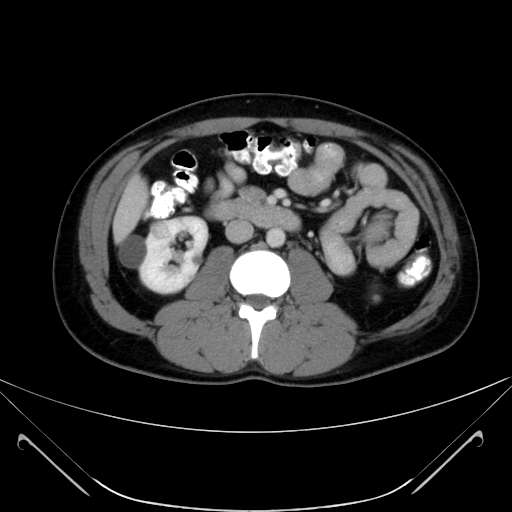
Picture 1: Axial slice of a venous-phase CT, soft-tissue window (W 360, L 60).
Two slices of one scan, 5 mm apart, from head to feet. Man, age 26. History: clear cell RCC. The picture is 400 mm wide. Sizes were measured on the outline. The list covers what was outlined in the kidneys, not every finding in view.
The picture shows a right renal cyst (no. 1), 27 mm in long axis, averaging 5 HU. The right kidney is seen (70 × 50 mm). A right renal cyst (no. 2) is seen (9 × 8 mm). The left kidney is seen (7 × 6 mm).
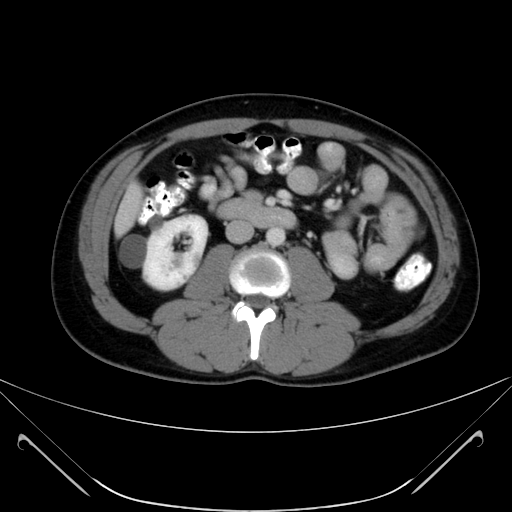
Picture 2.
A right renal cyst (no. 1) is seen (27 × 23 mm, averaging 5 HU). The picture shows the right kidney, 69 × 47 mm. The picture shows the edge of the right renal cyst (no. 2), 4 × 4 mm.